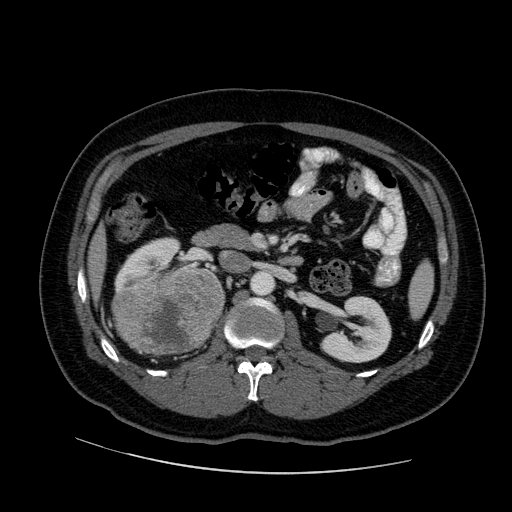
Picture 1: Axial slice of a contrast-enhanced CT, soft-tissue window (W 450, L 110). 412 mm wide.
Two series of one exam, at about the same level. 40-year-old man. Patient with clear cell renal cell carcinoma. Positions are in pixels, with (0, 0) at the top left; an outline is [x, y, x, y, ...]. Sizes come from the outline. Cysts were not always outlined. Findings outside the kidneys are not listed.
The right kidney is seen; outline [172, 237, 179, 240, 182, 249, 198, 264, 198, 267, 189, 264, 145, 276, 115, 293, 116, 275, 127, 255, 150, 240]. The region outlined for the mass in the right kidney is seen; outline [190, 265, 206, 268, 217, 276, 224, 291, 225, 302, 222, 313, 213, 324, 211, 335, 198, 348, 181, 353, 154, 356, 132, 349, 117, 335, 111, 303, 114, 295, 121, 289, 145, 277]. The picture shows the left kidney, about 185 HU; outline [364, 296, 374, 299, 388, 319, 388, 345, 374, 359, 359, 363, 341, 361, 322, 350, 323, 338, 336, 332, 354, 341, 359, 339, 354, 333, 364, 320, 358, 316, 347, 314, 344, 305, 350, 297].
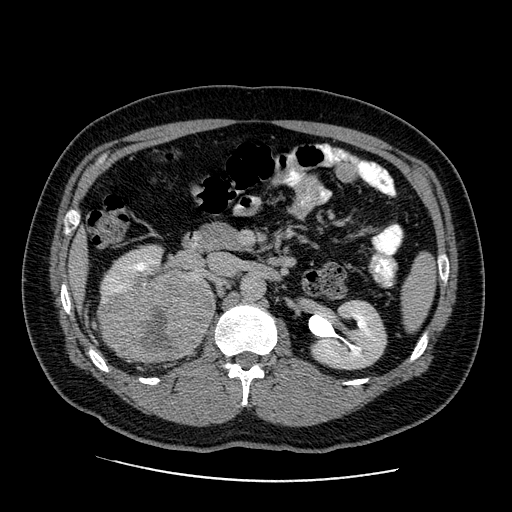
Picture 2: Contrast-enhanced CT (delayed phase), axial slice, soft-tissue window (W 360, L 60). 397 mm wide.
The picture shows the right kidney, mean 120 HU; outline [142, 245, 160, 245, 163, 250, 163, 262, 167, 254, 171, 254, 183, 268, 192, 271, 175, 268, 133, 280, 101, 299, 100, 284, 104, 273, 113, 260]. The picture shows the region outlined for the mass in the right kidney, outline [174, 269, 194, 272, 209, 284, 215, 299, 215, 310, 203, 338, 191, 355, 172, 361, 148, 364, 129, 362, 116, 355, 104, 343, 97, 312, 101, 300, 106, 295, 133, 281]. The picture shows the left kidney, 62 × 52 mm; outline [364, 301, 377, 312, 386, 334, 386, 344, 379, 359, 360, 369, 336, 369, 314, 360, 311, 354, 311, 344, 316, 339, 316, 335, 324, 327, 329, 314, 336, 312, 345, 302].